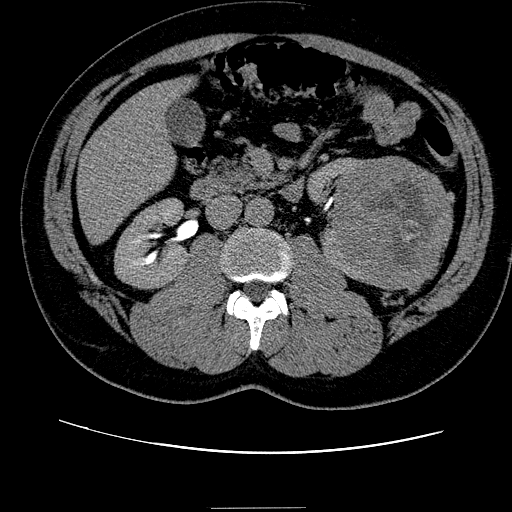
Axial slice of a contrast-enhanced CT (delayed phase), soft-tissue window, mean of 5 thin slices.
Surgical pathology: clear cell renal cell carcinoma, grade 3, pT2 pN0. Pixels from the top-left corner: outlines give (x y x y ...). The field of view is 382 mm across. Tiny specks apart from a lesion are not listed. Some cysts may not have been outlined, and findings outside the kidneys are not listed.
- Right kidney: 74 × 53 mm; outline (176 198 183 205 184 216 174 226 165 227 157 244 149 250 159 247 160 250 165 240 175 235 177 226 182 223 182 244 188 256 183 269 171 282 150 290 140 289 122 281 114 266 115 250 122 233 148 206 163 199)
- Left kidney (part 1 of 2): outline (338 158 357 159 335 182 330 193 332 203 326 217 325 213 320 213 319 206 309 196 307 185 310 175)
- Left kidney (part 2 of 2): outline (326 227 323 239 348 275 328 261 324 254 321 237)
- Tumor in the left kidney: 107 × 100 mm; outline (387 156 407 159 437 176 444 189 453 195 451 232 439 257 437 271 416 291 391 291 352 277 340 265 323 239 329 223 327 218 333 202 335 182 358 160)